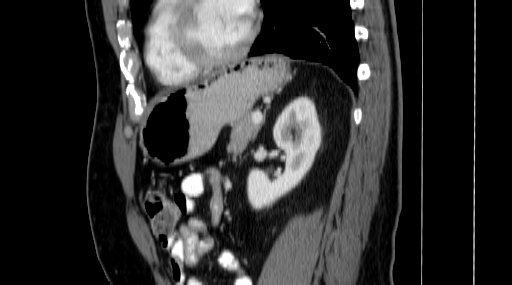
TECHNIQUE: Contrast-enhanced CT, sagittal reformat, soft-tissue window (W 400, L 90).
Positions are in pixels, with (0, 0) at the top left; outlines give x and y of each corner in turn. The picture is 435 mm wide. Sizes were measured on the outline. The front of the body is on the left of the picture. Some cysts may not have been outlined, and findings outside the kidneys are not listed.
FINDINGS: The left kidney is seen; <outline>295 97 309 97 314 103 320 124 320 144 312 164 295 187 272 204 257 210 247 196 247 177 255 167 265 171 271 179 276 171 283 169 285 156 273 136 275 121 285 106</outline>.